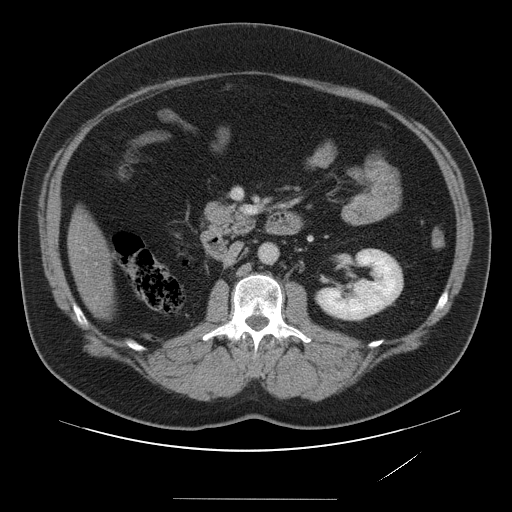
Contrast-enhanced CT, axial slice, soft-tissue window (W 400, L 40).
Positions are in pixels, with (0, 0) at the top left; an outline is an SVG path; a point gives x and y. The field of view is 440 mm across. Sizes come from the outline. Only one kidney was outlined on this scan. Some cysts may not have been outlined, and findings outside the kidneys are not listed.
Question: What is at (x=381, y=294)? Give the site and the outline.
Answer: Left kidney, 8.0 × 5.5 cm; outline M373 248L384 251L394 257L401 267L403 284L400 294L391 305L366 318L348 320L333 317L316 302V292L323 287L331 285L324 282L326 278H331L342 285L351 280V278L346 277L341 266L349 258L354 257L357 251Z.